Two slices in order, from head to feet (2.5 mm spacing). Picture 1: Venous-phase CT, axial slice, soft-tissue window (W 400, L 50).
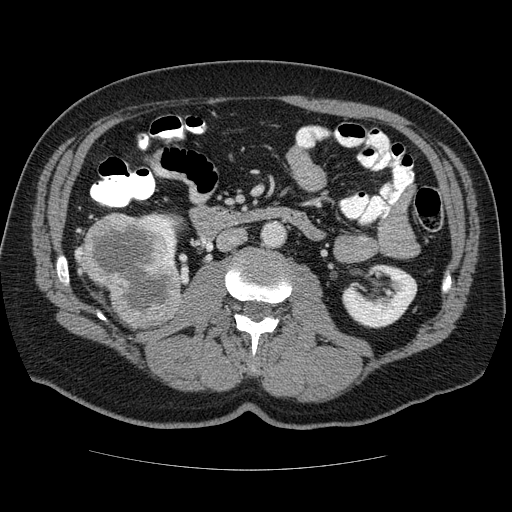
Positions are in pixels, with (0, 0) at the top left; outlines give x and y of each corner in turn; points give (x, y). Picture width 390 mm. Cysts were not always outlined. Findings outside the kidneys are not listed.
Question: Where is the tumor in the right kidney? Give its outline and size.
Answer: <outline>119 213 146 219 160 231 170 249 178 273 181 299 174 316 159 326 134 329 123 323 111 307 108 290 96 285 84 270 82 245 86 233 96 220 108 214</outline>, 94 × 65 mm, mean 75 HU.
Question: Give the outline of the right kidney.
Answer: <outline>152 214 169 214 181 219 182 222 176 231 177 240 174 256 160 230 143 217</outline>.
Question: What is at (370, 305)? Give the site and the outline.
Answer: Left kidney, 57 mm in long axis; <outline>386 265 409 274 415 281 415 295 396 320 384 326 371 327 352 319 343 300 344 291 351 284 356 284 365 295 383 295 387 292 388 277 368 274 371 267</outline>.
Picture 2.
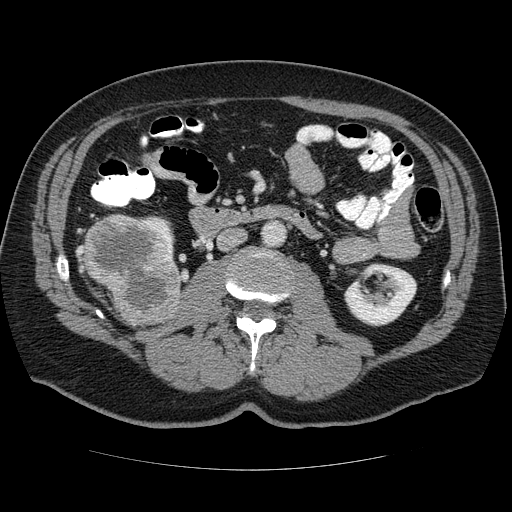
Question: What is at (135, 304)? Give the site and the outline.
Answer: Tumor in the right kidney, 94 × 63 mm, about 75 HU; <outline>121 214 147 219 162 232 171 249 180 279 179 302 172 318 143 327 133 327 120 319 113 307 109 291 89 277 83 262 86 233 96 221 108 215</outline>.
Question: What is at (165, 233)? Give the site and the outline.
Answer: Right kidney, about 150 HU; <outline>158 217 169 221 173 236 172 251 162 232 147 218</outline>.
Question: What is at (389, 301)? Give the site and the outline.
Answer: Left kidney, 56 mm in long axis; <outline>372 264 399 268 409 273 415 282 415 293 405 310 394 320 381 325 370 325 355 318 345 299 346 290 357 280 362 290 386 294 387 289 380 283 386 280 386 277 378 277 373 274 362 277 362 272</outline>.
The tumor in the right kidney proved to be renal cell carcinoma of the clear cell type.